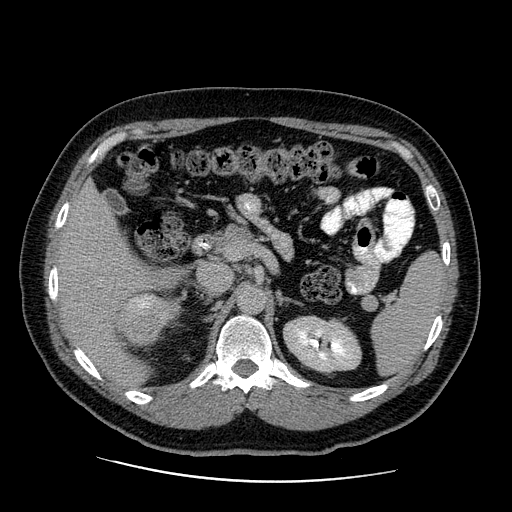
TECHNIQUE: Axial slice of a delayed-phase CT, soft-tissue window (W 360, L 60).
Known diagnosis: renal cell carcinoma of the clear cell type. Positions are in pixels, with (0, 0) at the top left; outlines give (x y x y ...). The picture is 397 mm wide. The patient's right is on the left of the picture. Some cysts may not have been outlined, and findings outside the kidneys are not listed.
FINDINGS:
1. The right kidney is seen (mean 125 HU); outline (152 293 163 298 158 303 154 303 148 308 132 312 120 312 125 302 137 294).
2. The edge of the region outlined for the tumor in the right kidney is seen; outline (163 299 177 299 179 314 163 327 154 343 135 347 118 332 116 321 120 313 148 309).
3. Left kidney: 66 mm in long axis; outline (307 315 327 320 333 318 338 319 348 327 358 341 361 351 359 364 354 369 327 373 307 367 286 346 282 335 283 326 290 320).